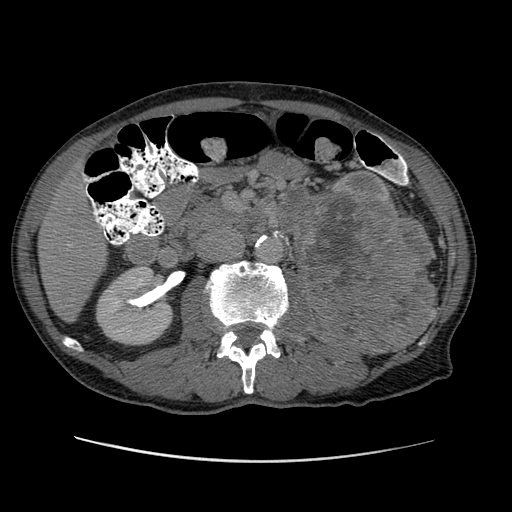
Picture 1: Axial slice of a contrast-enhanced CT (delayed phase), soft-tissue window (W 450, L 110).
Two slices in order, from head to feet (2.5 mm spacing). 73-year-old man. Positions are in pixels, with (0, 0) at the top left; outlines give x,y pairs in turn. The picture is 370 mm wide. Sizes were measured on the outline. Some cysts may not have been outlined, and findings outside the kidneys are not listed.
The right kidney is seen (59 × 54 mm, mean 190 HU); outline (135,267,146,267,153,271,160,291,171,307,172,317,160,336,151,343,126,345,104,334,95,318,95,307,108,284,119,274). Mass in the left kidney: 145 × 107 mm, mean 70 HU; outline (366,171,379,177,385,184,400,215,411,216,423,225,435,253,427,269,437,290,437,300,432,320,413,343,399,350,373,356,320,338,316,319,303,295,292,237,280,228,277,214,278,196,291,184,303,184,310,191,317,192,347,173).
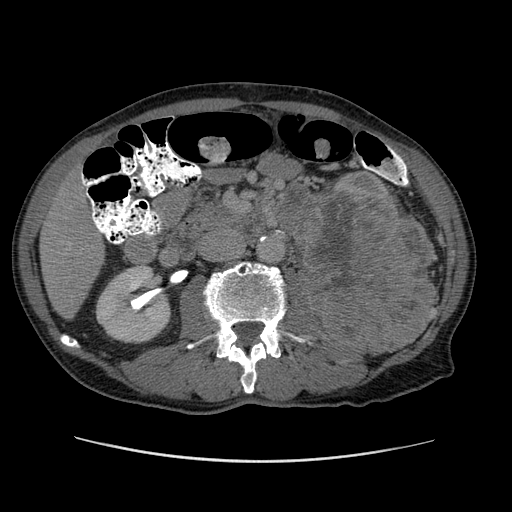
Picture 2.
Right kidney: 58 × 54 mm, averaging 175 HU; outline (144,266,151,268,168,300,170,317,164,328,152,339,139,344,123,343,106,333,95,316,95,306,105,287,115,276,129,268). A mass in the left kidney is seen (146 mm in long axis, about 70 HU); outline (347,173,371,173,398,200,400,213,413,216,426,229,435,252,434,261,428,269,438,297,433,306,432,319,412,343,374,355,324,338,320,322,310,311,304,296,303,275,292,239,279,227,276,214,277,196,290,183,303,183,311,190,319,191,331,186).
The mass in the left kidney proved to be renal cell carcinoma of the clear cell type.